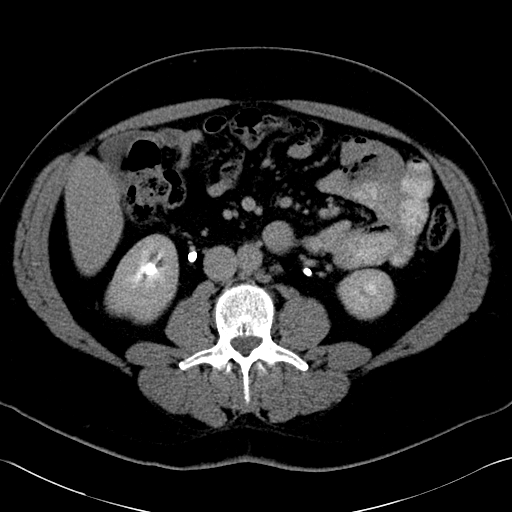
Picture 1: Axial slice of a delayed-phase CT, soft-tissue window (W 300, L 70).
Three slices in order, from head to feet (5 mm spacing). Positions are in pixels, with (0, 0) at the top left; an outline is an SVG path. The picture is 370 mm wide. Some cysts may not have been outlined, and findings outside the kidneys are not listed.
The picture shows the right kidney, 70 × 48 mm; outline M154 233L167 237L174 245L179 265L176 290L168 306L157 319L145 324L109 313L104 303L105 294L122 256L137 241Z. Left kidney: 43 mm in long axis, mean 95 HU; outline M360 269H376L385 272L390 278L394 289V298L389 308L371 320L358 319L353 316L342 304L336 292L341 279Z.
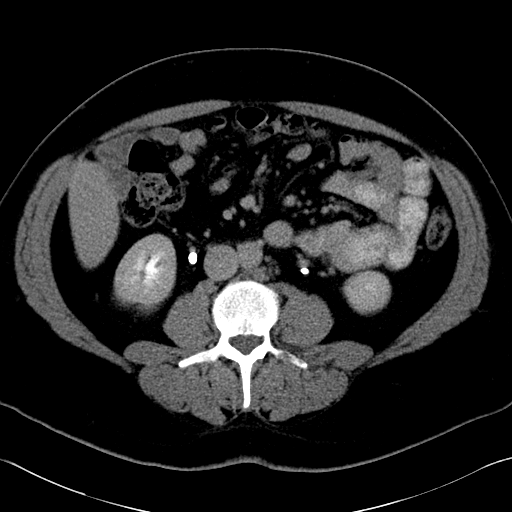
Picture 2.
The right kidney is seen (61 mm in long axis); outline M152 233H161L171 241L175 252V280L170 295L157 309L146 314L117 304L112 298L113 280L120 258L139 239Z. The picture shows the left kidney, 37 × 32 mm, averaging 85 HU; outline M374 270L387 276L391 288L390 297L386 306L374 313L361 314L349 305L342 294L341 287L344 281L354 273Z.
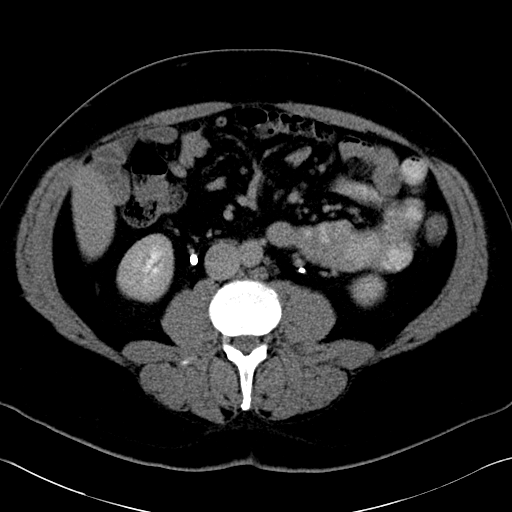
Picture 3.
The picture shows the right kidney, 53 × 40 mm, mean 100 HU; outline M152 233H161L170 241L173 253V272L168 289L152 302L126 297L119 292L116 281L121 258L139 239Z. Left kidney: 27 mm in long axis, mean 60 HU; outline M369 273L379 275L385 282L384 293L382 299L368 306H362L355 303L349 289V286L353 279Z.